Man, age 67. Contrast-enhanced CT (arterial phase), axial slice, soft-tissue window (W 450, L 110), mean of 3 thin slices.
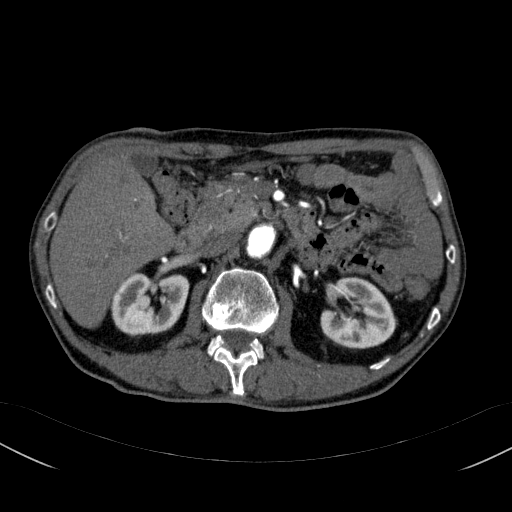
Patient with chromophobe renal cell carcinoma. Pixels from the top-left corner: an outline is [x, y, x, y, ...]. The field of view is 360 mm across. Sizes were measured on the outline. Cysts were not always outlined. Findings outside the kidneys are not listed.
Right kidney: 61 × 47 mm; outline [140, 273, 151, 278, 173, 274, 187, 277, 189, 286, 185, 304, 169, 329, 132, 335, 118, 329, 112, 316, 114, 293, 128, 277]. Left kidney: 55 × 49 mm; outline [345, 277, 365, 279, 384, 295, 396, 323, 393, 333, 379, 345, 349, 348, 339, 345, 322, 331, 321, 314, 323, 309, 330, 307, 326, 302, 326, 293, 339, 279].